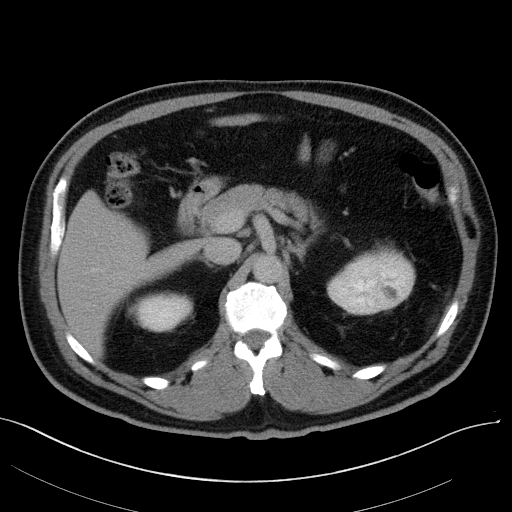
Picture 1: Axial slice of a delayed-phase CT, soft-tissue window.
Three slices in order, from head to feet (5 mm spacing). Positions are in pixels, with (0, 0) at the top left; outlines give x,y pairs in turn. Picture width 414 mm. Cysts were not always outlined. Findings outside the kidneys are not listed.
- Right kidney: 54 mm in long axis; outline (166,290,184,293,193,301,192,316,172,331,149,331,137,325,127,311,136,298)
- Left kidney: 75 × 53 mm; outline (378,243,390,244,403,251,414,266,415,281,407,299,394,307,376,313,358,315,346,313,328,298,327,280,357,254,371,250)
- Left renal cyst: 14 × 10 mm; outline (386,286,395,288,396,290,396,297,393,299,387,298,383,294,381,288)
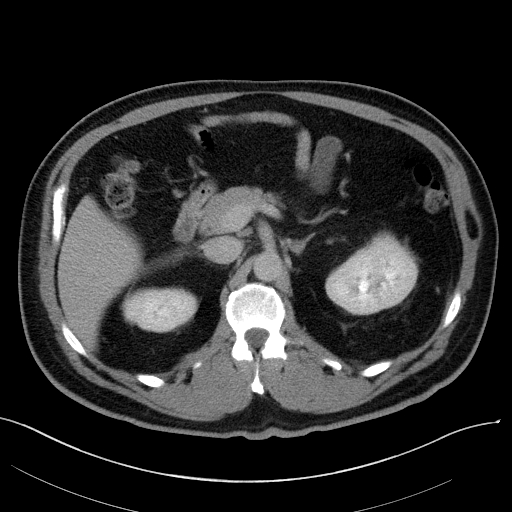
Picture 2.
- Right kidney: 63 × 37 mm; outline (138,288,183,288,193,293,198,301,196,312,185,325,160,333,130,324,125,320,122,313,124,297)
- Left kidney: 79 × 58 mm; outline (378,232,389,232,415,256,418,271,415,287,400,303,377,313,359,315,346,312,328,298,325,287,327,276)
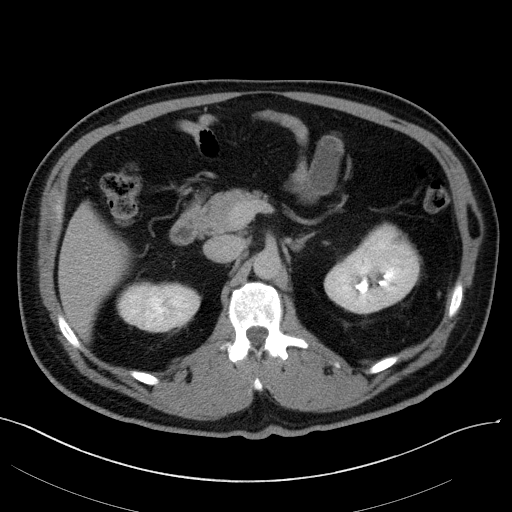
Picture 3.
- Right kidney: 69 × 42 mm; outline (139,281,156,284,165,281,178,282,196,289,200,297,198,310,185,326,168,332,148,332,126,323,118,313,116,302,123,288)
- Left kidney: 82 × 60 mm; outline (384,223,393,224,413,245,419,256,419,276,415,286,402,300,373,313,352,313,329,300,324,287,328,270,354,249,374,226)